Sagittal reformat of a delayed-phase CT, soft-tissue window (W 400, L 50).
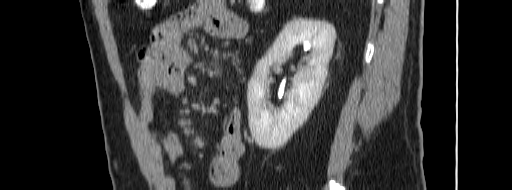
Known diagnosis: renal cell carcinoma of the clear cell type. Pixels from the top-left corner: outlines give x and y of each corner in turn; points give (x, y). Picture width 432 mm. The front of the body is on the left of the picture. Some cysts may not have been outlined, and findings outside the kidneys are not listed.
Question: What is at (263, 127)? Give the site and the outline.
Answer: Left kidney, 121 mm in long axis; <outline>293 18 316 18 327 21 334 27 336 37 323 94 305 124 283 147 276 150 259 147 250 135 246 102 247 83 257 60 284 24</outline>.